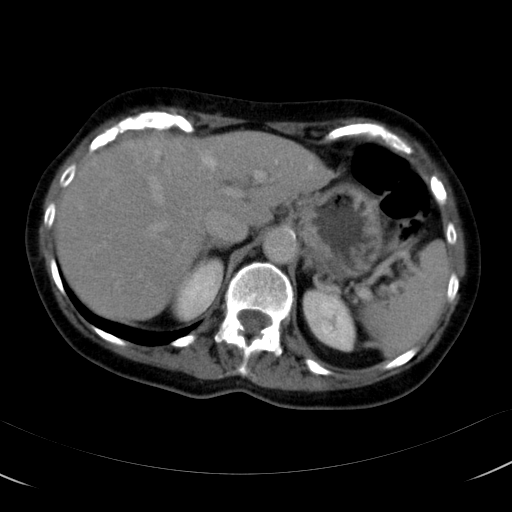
Picture 1: Axial slice of a venous-phase CT, soft-tissue window (W 450, L 110).
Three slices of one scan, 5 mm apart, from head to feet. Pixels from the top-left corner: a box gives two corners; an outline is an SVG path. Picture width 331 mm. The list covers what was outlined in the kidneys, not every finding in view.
| Finding | Details | Position |
|---|---|---|
| Right kidney | 4.8 cm in long axis, about 165 HU | outline M208 257H217L223 263V275L215 299L195 319L182 321L177 319L170 305L182 281L197 262Z |
| Left kidney | 4.9 × 3.0 cm, averaging 175 HU | outline M327 288L338 292L352 313L355 325L353 350L343 352L327 346L315 338L306 323L302 301L306 290Z |
| Outer part of the left renal cyst | 0.7 × 0.6 cm | box x1=354 y1=340 x2=362 y2=348 |
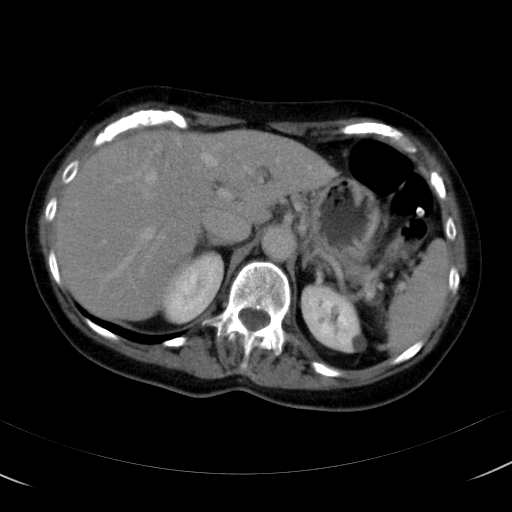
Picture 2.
| Finding | Details | Position |
|---|---|---|
| Right kidney | 5.5 cm in long axis, mean 180 HU | outline M214 251L221 255L222 281L207 308L186 323L175 324L165 320L161 313L162 300L170 278L176 270L199 253Z |
| Left kidney | 5.4 × 3.4 cm, mean 180 HU | outline M315 283L331 286L354 303L359 315L361 333L353 336L350 339L354 352L346 353L329 348L313 338L300 308V296L306 285Z |
| Left renal cyst | 1.2 × 1.1 cm, about 20 HU | outline M360 334L366 340V347L356 352L351 346V339L353 336Z |
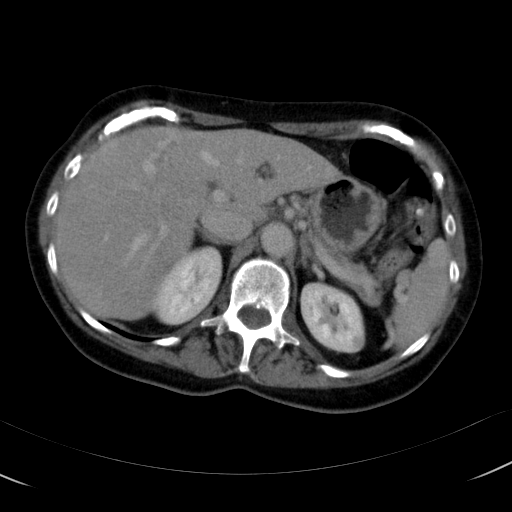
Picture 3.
| Finding | Details | Position |
|---|---|---|
| Right kidney | 6.0 × 3.4 cm, mean 180 HU | outline M216 247L222 257V275L210 302L185 323H162L154 317L153 308L163 277L176 260L192 248Z |
| Left kidney | 5.5 × 3.6 cm, averaging 170 HU | outline M321 282L353 296L361 311L364 327V342L360 337L352 340L355 346L361 348L353 353L336 352L313 338L300 312L299 298L304 284Z |
| Left renal cyst | 0.8 × 0.6 cm | box x1=353 y1=338 x2=363 y2=347 |